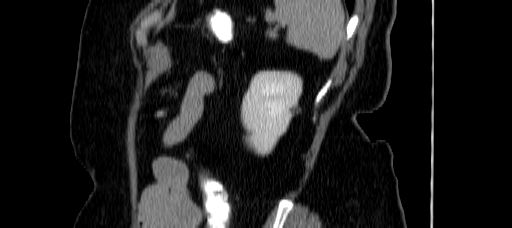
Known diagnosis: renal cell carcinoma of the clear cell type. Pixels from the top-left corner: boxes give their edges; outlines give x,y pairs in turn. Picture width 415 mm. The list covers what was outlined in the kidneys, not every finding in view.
- Left kidney: 7.5 cm in long axis; outline (274,69,293,71,300,74,303,81,303,91,298,103,289,109,293,116,288,128,271,153,266,156,258,156,245,147,242,138,244,131,240,112,244,93,258,71)
- Left renal cyst: 0.9 × 0.7 cm; box (left=289, top=105, right=300, bottom=113)
Sagittal reformat of a contrast-enhanced CT (delayed phase), soft-tissue window (W 400, L 90).